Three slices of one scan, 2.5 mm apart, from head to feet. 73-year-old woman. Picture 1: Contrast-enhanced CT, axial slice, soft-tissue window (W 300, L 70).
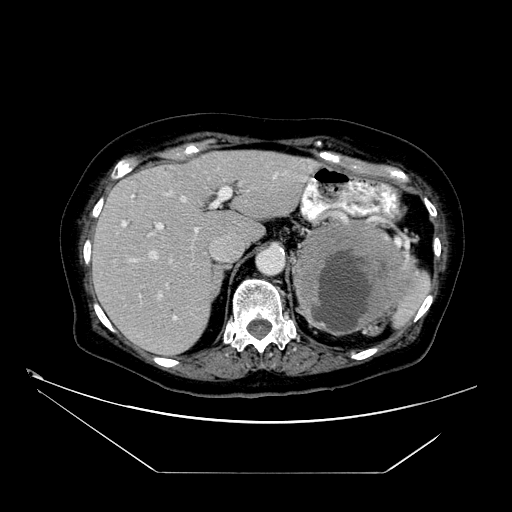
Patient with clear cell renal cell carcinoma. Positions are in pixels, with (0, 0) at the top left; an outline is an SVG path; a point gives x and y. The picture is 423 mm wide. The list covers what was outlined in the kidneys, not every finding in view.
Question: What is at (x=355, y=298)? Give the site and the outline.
Answer: Region outlined for the mass in the left kidney; outline M333 212H340L351 219H369L385 231L398 253L405 278L394 307L384 316L362 329L338 336L312 326L298 311L292 277L293 266L307 234Z.
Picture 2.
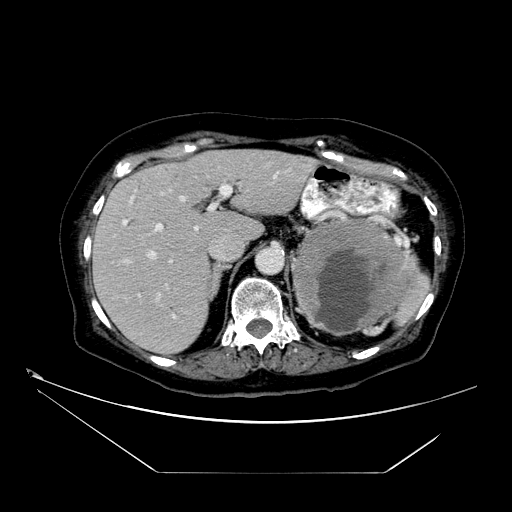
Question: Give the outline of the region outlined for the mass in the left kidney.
Answer: Outline M336 211L351 218H372L378 222L398 250L406 276L405 288L393 310L369 327L340 336L311 326L299 311L291 270L297 249L306 232L322 221L329 212Z.
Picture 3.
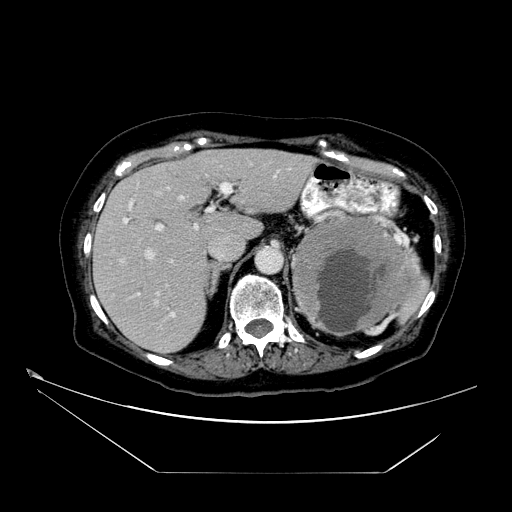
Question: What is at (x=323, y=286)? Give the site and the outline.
Answer: Region outlined for the mass in the left kidney; outline M330 211H339L357 217L374 216L398 248L408 277V284L395 310L389 311L368 329L342 336L311 326L300 311L292 285L291 264L305 231Z.